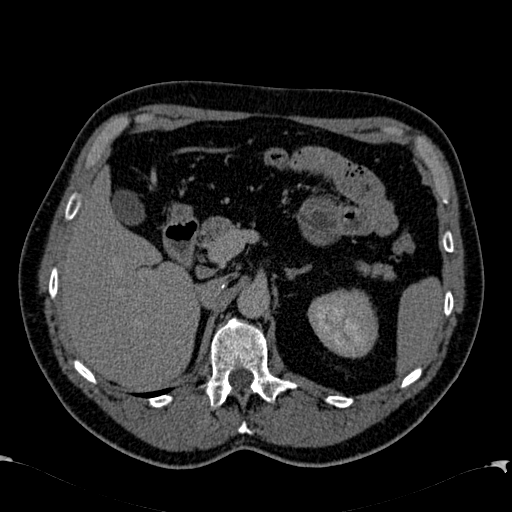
Picture 1: Axial slice of a contrast-enhanced CT (delayed phase), soft-tissue window (W 450, L 110), mean of 3 thin slices.
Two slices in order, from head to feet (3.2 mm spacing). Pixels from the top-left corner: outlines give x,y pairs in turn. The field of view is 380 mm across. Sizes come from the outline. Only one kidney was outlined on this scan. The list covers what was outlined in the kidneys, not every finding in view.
The left kidney is seen (57 × 50 mm, mean 105 HU); outline (340,289,348,291,357,289,365,292,377,320,377,337,366,355,355,358,345,357,323,346,314,332,307,314,311,302,316,297).
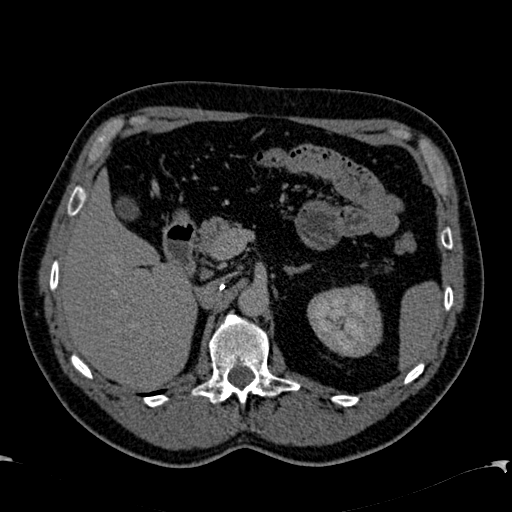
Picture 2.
The left kidney is seen (62 mm in long axis, averaging 105 HU); outline (365,284,373,290,379,305,382,338,373,351,363,356,342,356,319,341,309,323,307,305,313,295,322,291).